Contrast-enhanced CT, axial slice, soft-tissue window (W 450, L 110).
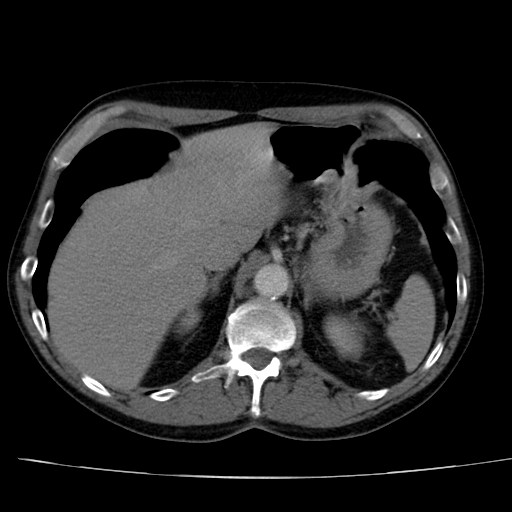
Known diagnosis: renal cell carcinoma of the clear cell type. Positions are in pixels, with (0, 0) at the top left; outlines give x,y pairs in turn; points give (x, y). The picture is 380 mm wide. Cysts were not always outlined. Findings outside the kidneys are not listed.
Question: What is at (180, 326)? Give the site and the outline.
Answer: Right kidney, 24 × 13 mm, averaging 50 HU; outline (187,310,199,310,201,315,200,320,191,332,182,335,176,333,178,321).
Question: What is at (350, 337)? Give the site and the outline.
Answer: Left kidney, 40 × 28 mm, averaging 65 HU; outline (329,314,347,316,362,326,364,350,357,360,342,358,330,344,323,328,324,320).